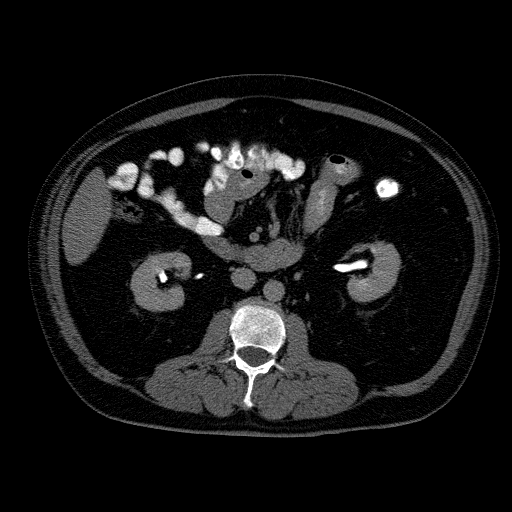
Picture 1: Axial slice of a delayed-phase CT, soft-tissue window.
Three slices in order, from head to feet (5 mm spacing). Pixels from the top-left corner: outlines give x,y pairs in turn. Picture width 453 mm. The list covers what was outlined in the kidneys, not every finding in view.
FINDINGS:
1. The picture shows the right kidney, 62 mm in long axis; outline (176,251,186,254,191,263,189,277,182,279,175,276,174,269,166,269,168,280,164,282,159,282,157,285,161,289,176,284,180,285,184,294,182,305,171,310,152,311,137,304,130,285,131,276,148,256,157,253).
2. The picture shows the left kidney, 60 mm in long axis; outline (366,243,390,243,396,248,401,262,394,285,383,296,370,301,360,302,354,300,347,288,350,275,364,276,370,269,369,266,348,271,348,264,359,259,366,259,371,264,374,259,368,249,354,252,354,248).
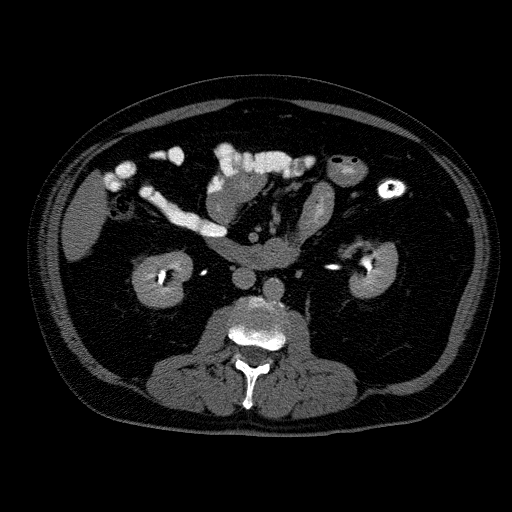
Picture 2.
FINDINGS:
1. The picture shows the right kidney, 60 × 50 mm; outline (174,251,186,253,191,259,192,269,189,278,181,283,183,296,180,302,163,308,149,307,141,303,131,281,137,264,155,255).
2. The picture shows the left kidney, 58 × 55 mm; outline (358,238,375,246,390,242,394,245,397,252,397,264,394,279,385,291,373,297,355,297,349,286,349,279,354,271,364,274,366,273,363,266,359,263,364,255,362,248,357,248,350,258,342,258,339,252,341,248,347,247).
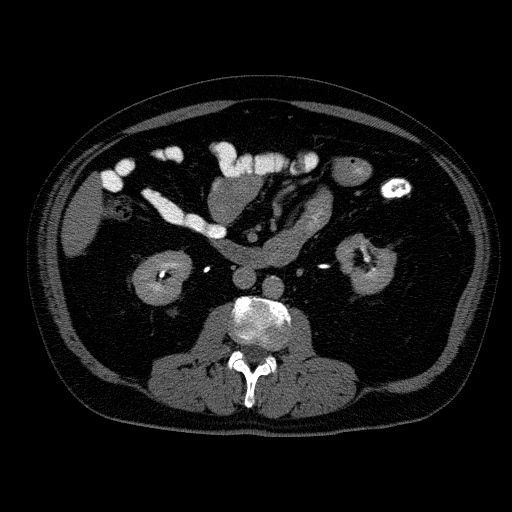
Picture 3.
FINDINGS:
1. The right kidney is seen (58 mm in long axis); outline (170,250,180,250,189,255,191,259,191,270,182,283,179,298,163,305,154,305,143,302,138,297,131,278,142,261,156,253).
2. The left kidney is seen (56 mm in long axis); outline (362,234,374,247,389,247,396,254,391,280,380,291,362,295,353,290,350,276,340,268,336,253,339,244,347,237).